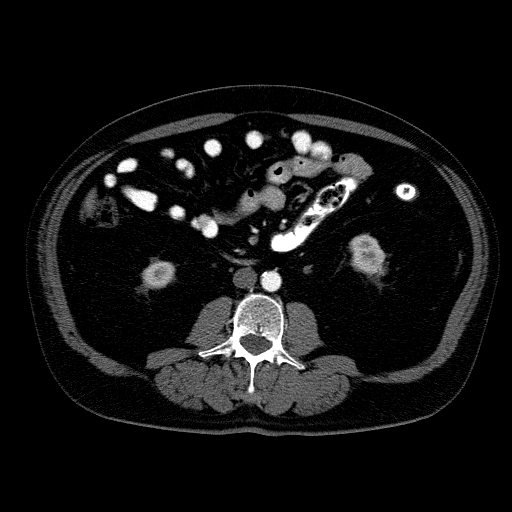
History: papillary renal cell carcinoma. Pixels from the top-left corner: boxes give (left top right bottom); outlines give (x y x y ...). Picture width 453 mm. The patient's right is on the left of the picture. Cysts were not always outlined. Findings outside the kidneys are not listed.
The right kidney is seen (34 × 24 mm); outline (158 261 164 261 174 265 174 277 166 286 159 288 149 288 143 286 142 271 149 264). The left kidney is seen (39 × 30 mm); outline (367 234 374 237 385 254 385 257 377 273 366 274 353 268 350 263 352 253 348 246 353 237). Outer part of the region outlined for the mass in the lower pole of the left kidney: box (378 264 386 274).
Axial slice of a contrast-enhanced CT, soft-tissue window.